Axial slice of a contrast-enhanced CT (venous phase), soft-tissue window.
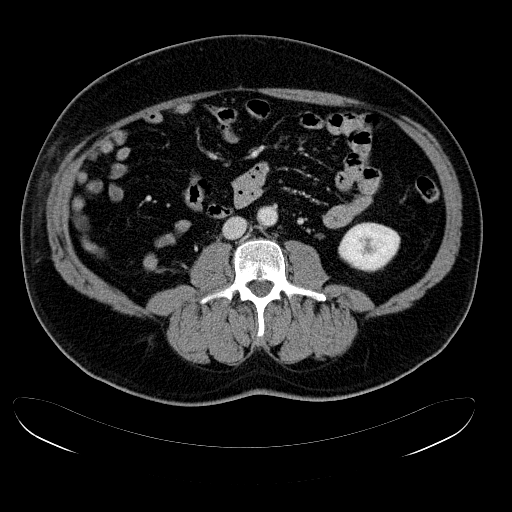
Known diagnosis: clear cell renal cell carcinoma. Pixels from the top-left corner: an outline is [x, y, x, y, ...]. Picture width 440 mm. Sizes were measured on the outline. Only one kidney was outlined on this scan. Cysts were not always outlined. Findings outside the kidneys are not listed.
The left kidney is seen (55 × 43 mm); outline [358, 223, 382, 224, 395, 230, 400, 237, 394, 256, 378, 270, 356, 269, 340, 257, 338, 249, 342, 237].